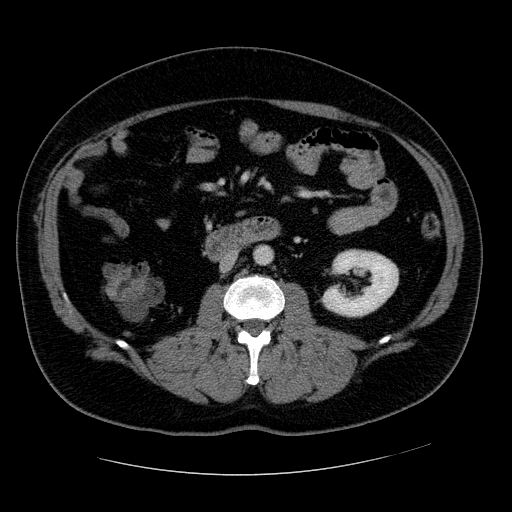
Picture 1: Contrast-enhanced CT, axial slice, soft-tissue window.
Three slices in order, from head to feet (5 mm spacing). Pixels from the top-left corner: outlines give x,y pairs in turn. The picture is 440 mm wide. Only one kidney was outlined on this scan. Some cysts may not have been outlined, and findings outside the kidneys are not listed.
FINDINGS: The picture shows the left kidney, 7.3 × 5.9 cm; outline (349,249,378,252,390,258,399,271,398,284,391,297,376,310,361,317,349,318,326,310,320,300,329,285,339,282,345,285,347,291,354,292,356,287,349,278,359,281,358,290,370,284,367,279,369,272,364,277,351,272,341,277,330,274,333,259,337,253).
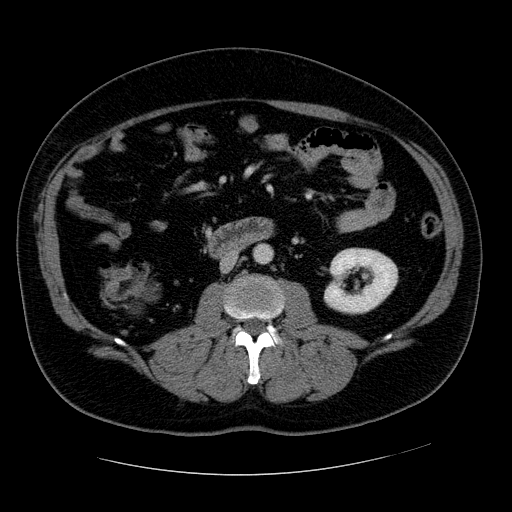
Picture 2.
FINDINGS: The picture shows the left kidney, 7.0 × 5.8 cm; outline (353,247,380,251,394,261,398,272,397,283,387,298,372,310,358,314,336,311,326,305,323,297,326,285,332,279,328,269,333,257,339,251).
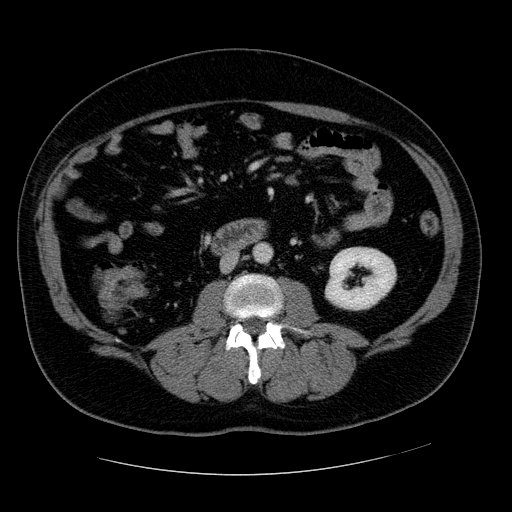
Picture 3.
FINDINGS: The left kidney is seen (6.8 × 5.6 cm); outline (364,246,377,249,393,259,396,270,394,285,385,298,366,310,350,311,336,307,325,299,324,293,330,262,343,249).